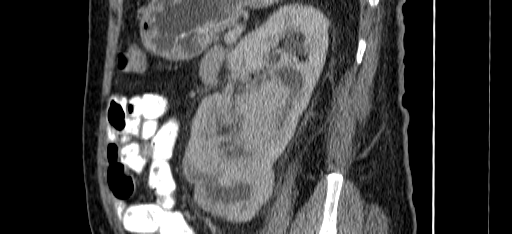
Sagittal reformat of a contrast-enhanced CT, soft-tissue window.
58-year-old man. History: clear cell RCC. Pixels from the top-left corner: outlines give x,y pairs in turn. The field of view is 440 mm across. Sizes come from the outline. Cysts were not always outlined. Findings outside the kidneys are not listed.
The left kidney (part 1 of 2) is seen (48 mm in long axis); outline (222,93,223,105,230,118,228,130,222,135,190,139,192,120,201,101,210,94). Left kidney (part 2 of 2): outline (287,3,307,3,319,7,329,19,328,45,318,81,288,142,284,124,290,103,298,99,304,85,303,75,286,64,274,70,272,79,252,81,245,75,231,76,226,61,227,54,239,40,263,23,272,12). A cyst or adjoining cysts in the left kidney is seen (146 mm in long axis); outline (290,65,303,75,304,85,298,99,289,103,283,125,288,140,272,166,274,185,270,198,257,214,243,223,232,223,213,216,195,202,194,185,182,174,182,159,189,140,222,136,228,130,231,118,224,105,223,90,230,77,245,75,252,82,272,79,277,68).